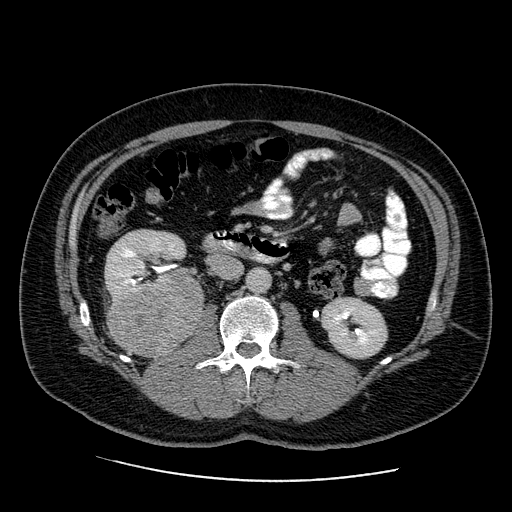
Axial slice of a delayed-phase CT, soft-tissue window (W 360, L 60).
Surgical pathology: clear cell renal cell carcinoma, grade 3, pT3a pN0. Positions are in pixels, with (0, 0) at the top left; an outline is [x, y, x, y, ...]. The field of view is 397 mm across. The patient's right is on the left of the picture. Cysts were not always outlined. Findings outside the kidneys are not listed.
The picture shows the right kidney, 74 × 49 mm; outline [146, 228, 174, 233, 184, 240, 187, 252, 180, 265, 191, 268, 192, 277, 175, 271, 156, 280, 126, 285, 118, 291, 111, 301, 104, 284, 105, 257, 120, 236, 134, 229]. The picture shows the region outlined for the tumor in the right kidney, outline [175, 272, 184, 273, 198, 281, 203, 294, 201, 315, 191, 337, 168, 354, 150, 358, 130, 354, 109, 337, 105, 312, 122, 287, 156, 281]. The picture shows the left kidney, 56 × 44 mm, averaging 130 HU; outline [350, 297, 373, 306, 381, 313, 387, 330, 387, 338, 382, 348, 365, 358, 353, 358, 341, 353, 330, 342, 321, 323, 321, 312, 325, 305, 338, 298].